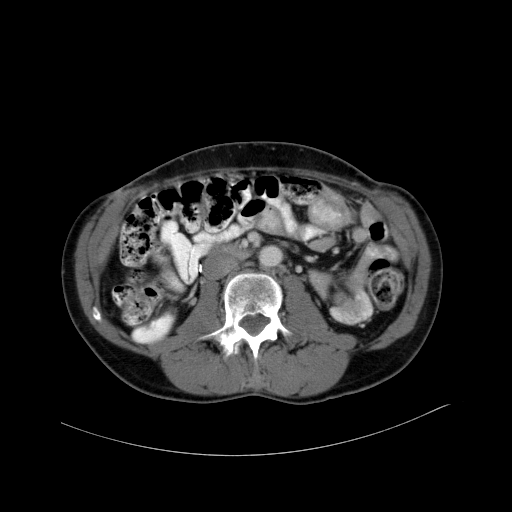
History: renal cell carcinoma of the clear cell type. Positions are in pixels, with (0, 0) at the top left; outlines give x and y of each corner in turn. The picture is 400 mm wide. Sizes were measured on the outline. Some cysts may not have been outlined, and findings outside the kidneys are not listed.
The right kidney is seen; <outline>165 314 170 314 173 317 174 321 169 332 155 341 147 343 140 342 133 335 135 330 150 323</outline>.
Axial slice of a contrast-enhanced CT (venous phase), soft-tissue window (W 400, L 90).